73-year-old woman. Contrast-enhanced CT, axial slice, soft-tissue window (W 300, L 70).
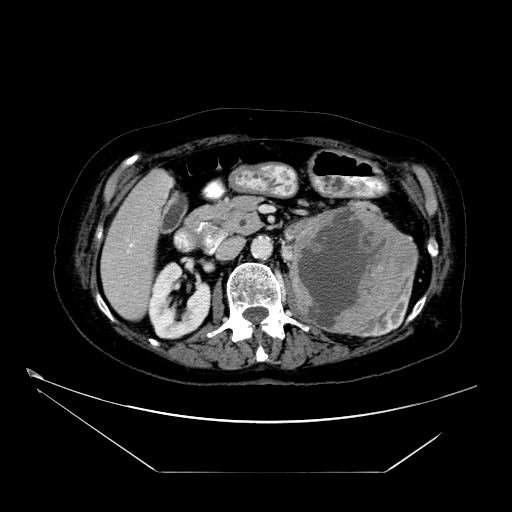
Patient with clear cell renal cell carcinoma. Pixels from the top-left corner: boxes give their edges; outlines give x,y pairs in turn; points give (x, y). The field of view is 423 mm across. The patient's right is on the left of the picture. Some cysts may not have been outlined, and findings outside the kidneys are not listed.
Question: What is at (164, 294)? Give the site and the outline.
Answer: Right kidney (part 1 of 2), 64 × 50 mm; outline (173,262,182,269,182,278,179,289,171,293,171,304,176,302,177,309,181,312,194,290,197,281,208,285,210,304,206,316,197,329,181,337,170,339,162,338,155,332,149,314,149,305,157,275,165,265).
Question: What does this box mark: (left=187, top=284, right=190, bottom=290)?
Answer: Right kidney (part 2 of 2), 6 × 3 mm.
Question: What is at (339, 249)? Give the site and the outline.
Answer: Region outlined for the tumor in the left kidney; outline (352,202,366,203,370,210,379,212,399,231,409,235,418,254,408,295,402,297,396,308,384,315,372,333,365,336,331,332,299,319,289,271,293,245,303,222,323,211).
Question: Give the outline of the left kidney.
Answer: Outline (408,296,408,306,398,328,385,334,367,336,379,325,380,320,384,315,396,308,402,297), about 110 HU.